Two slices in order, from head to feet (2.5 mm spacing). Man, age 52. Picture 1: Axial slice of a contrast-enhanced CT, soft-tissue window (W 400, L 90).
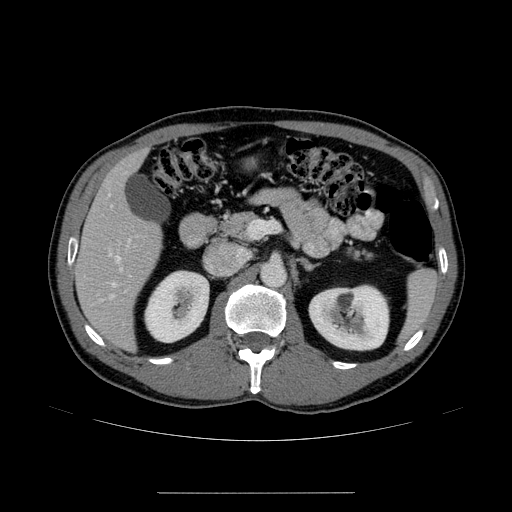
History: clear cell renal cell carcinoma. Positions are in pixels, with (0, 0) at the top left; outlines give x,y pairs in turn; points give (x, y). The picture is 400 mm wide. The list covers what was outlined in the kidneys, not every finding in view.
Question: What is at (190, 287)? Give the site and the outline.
Answer: Right kidney, 63 × 46 mm; outline (179,270,204,276,209,285,209,294,202,323,191,333,175,342,156,341,146,328,143,317,148,299,157,284,165,276).
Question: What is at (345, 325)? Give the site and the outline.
Answer: Left kidney, 66 × 55 mm; outline (362,284,374,286,384,294,389,308,388,329,382,345,372,349,355,350,337,347,326,341,309,316,308,307,313,296,332,288,352,288).
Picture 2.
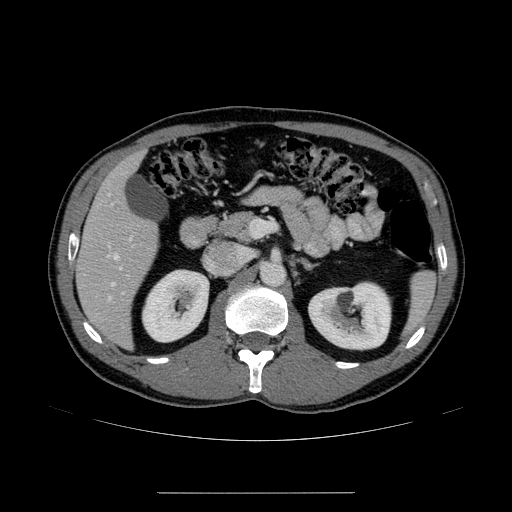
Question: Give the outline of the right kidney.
Answer: Outline (181,269,202,274,208,280,209,289,202,321,192,332,175,341,163,343,152,339,146,331,141,316,145,300,157,281), 64 × 47 mm.
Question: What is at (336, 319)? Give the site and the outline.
Answer: Left kidney, 67 mm in long axis; outline (364,281,377,284,388,296,391,306,389,330,381,345,361,350,338,347,325,339,311,323,308,304,318,292,334,287,350,288).